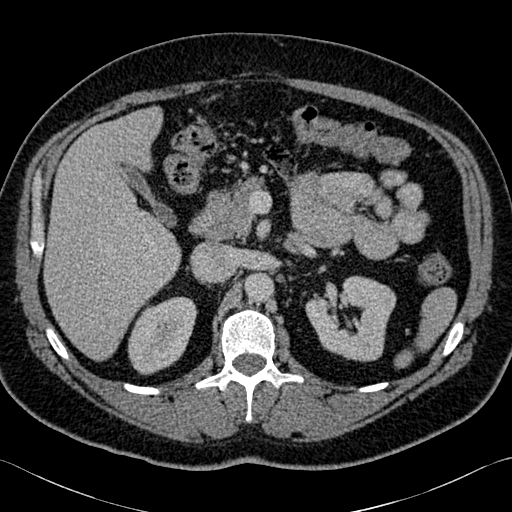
Picture 1: Contrast-enhanced CT, axial slice, soft-tissue window.
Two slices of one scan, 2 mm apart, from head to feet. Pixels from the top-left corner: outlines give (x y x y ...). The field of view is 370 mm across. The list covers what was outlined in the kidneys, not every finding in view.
- Right kidney: 65 × 41 mm; outline (174 297 190 299 195 305 196 316 181 356 153 373 139 373 130 359 129 341 142 311)
- Left kidney: 66 mm in long axis; outline (358 276 387 286 395 299 386 322 381 356 374 360 361 361 323 348 308 319 306 302 314 297 329 300 330 294 334 294 339 327 354 333 356 330 353 324 359 318 361 309 346 302 342 295 342 285 346 279)
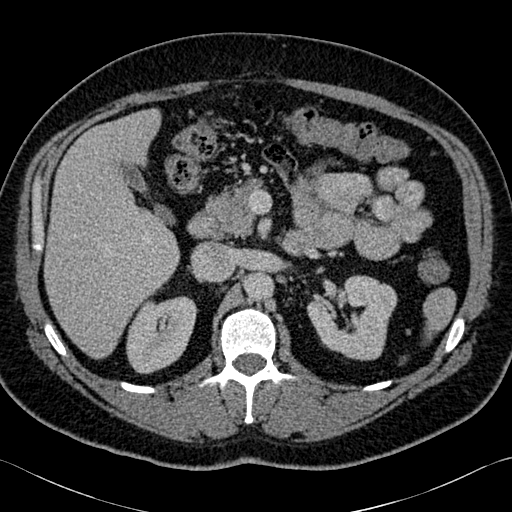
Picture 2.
- Right kidney: 66 mm in long axis; outline (176 297 193 300 196 307 195 321 182 354 151 373 137 372 128 358 127 342 129 329 140 309 149 301 157 304)
- Left kidney: outline (352 276 366 276 392 287 396 296 382 351 374 359 351 358 329 349 322 343 308 316 308 304 322 298 329 302 338 328 343 328 351 323 363 308 349 303 345 294 345 283)